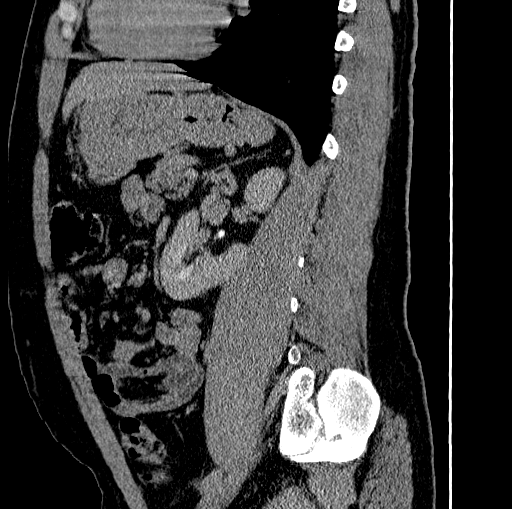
TECHNIQUE: Contrast-enhanced CT (delayed phase), sagittal reformat, soft-tissue window (W 300, L 70).
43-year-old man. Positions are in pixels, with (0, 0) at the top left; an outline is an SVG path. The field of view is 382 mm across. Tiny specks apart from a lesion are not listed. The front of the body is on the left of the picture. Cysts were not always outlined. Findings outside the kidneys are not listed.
FINDINGS:
1. The picture shows the left kidney (part 1 of 2), about 75 HU; outline M202 205L214 212L219 210L223 215L221 223L210 225L212 234L220 229L223 236L213 243L206 244L209 245L213 255L223 253L233 244H244L246 253L237 252L232 273L221 284L195 297L183 300L172 298L161 284L159 263L178 220L192 209H198Z.
2. Left kidney (part 2 of 2): 43 × 25 mm; outline M266 167L281 169L284 174L282 186L271 207L264 212H243V190L249 177Z.
3. Outer part of the left renal mass: 18 × 9 mm; outline M237 252H240L241 255L246 254V259L242 266L232 272L233 265L239 254Z.